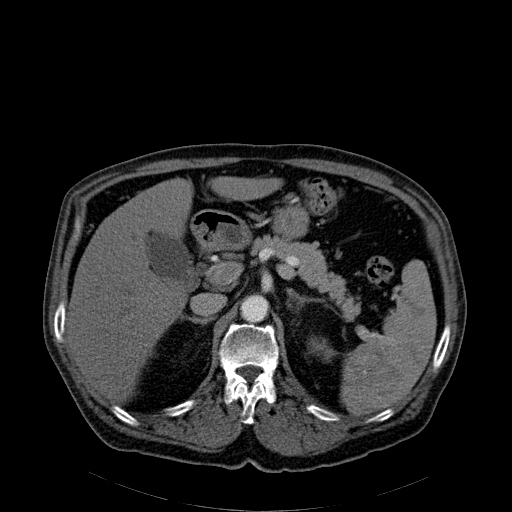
Picture 1: Axial slice of an arterial-phase CT, soft-tissue window (W 400, L 90).
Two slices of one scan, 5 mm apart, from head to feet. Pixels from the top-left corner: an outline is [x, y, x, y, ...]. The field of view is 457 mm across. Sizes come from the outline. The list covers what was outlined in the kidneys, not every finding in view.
The left kidney is seen (2.8 × 1.9 cm); outline [313, 335, 323, 338, 335, 351, 335, 354, 330, 360, 324, 361, 320, 357, 308, 352, 307, 342, 310, 336].
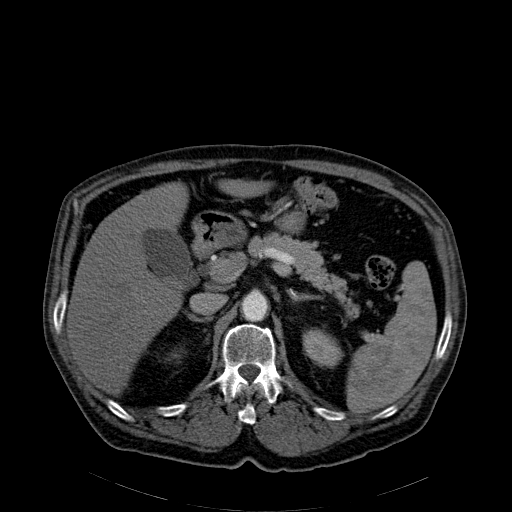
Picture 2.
Right kidney: outline [180, 349, 183, 351, 178, 362, 176, 358, 167, 360, 169, 353, 173, 350]. The left kidney is seen (4.2 × 2.9 cm); outline [313, 328, 321, 329, 337, 340, 343, 354, 337, 365, 332, 367, 320, 366, 314, 364, 305, 355, 303, 349, 303, 334, 306, 330].